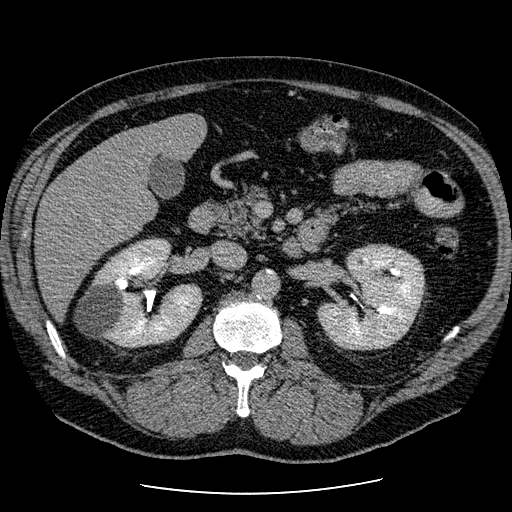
Picture 1: Axial slice of a contrast-enhanced CT (delayed phase), soft-tissue window (W 360, L 60).
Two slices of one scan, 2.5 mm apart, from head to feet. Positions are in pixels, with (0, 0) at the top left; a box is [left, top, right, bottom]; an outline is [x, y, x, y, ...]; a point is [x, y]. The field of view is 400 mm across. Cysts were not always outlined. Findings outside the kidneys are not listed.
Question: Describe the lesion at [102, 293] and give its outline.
Answer: Cyst in the middle part of the right kidney, 48 × 36 mm, averaging 15 HU; outline [112, 282, 123, 296, 122, 315, 115, 327, 103, 336, 89, 338, 79, 331, 73, 319, 78, 301, 89, 286].
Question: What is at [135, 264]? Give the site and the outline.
Answer: Right kidney; outline [151, 237, 166, 239, 171, 245, 170, 253, 176, 256, 184, 272, 176, 274, 167, 272, 161, 276, 157, 283, 157, 291, 150, 314, 156, 313, 163, 296, 180, 283, 192, 283, 200, 287, 202, 295, 201, 305, 191, 323, 171, 341, 139, 347, 118, 346, 102, 337, 119, 321, 125, 305, 124, 296, 114, 282, 92, 284, 92, 280, 109, 256, 136, 241].
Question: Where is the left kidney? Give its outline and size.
Answer: Outline [369, 244, 385, 244, 416, 256, 423, 269, 424, 292, 413, 322, 395, 344, 380, 348, 350, 349, 339, 347, 329, 339, 318, 320, 317, 312, 324, 302, 333, 300, 328, 294, 329, 288, 347, 300, 349, 304, 355, 305, 358, 313, 362, 313, 358, 304, 349, 297, 351, 288, 342, 281, 336, 283, 333, 282, 340, 270, 346, 269, 346, 259, 349, 252], 94 mm in long axis.
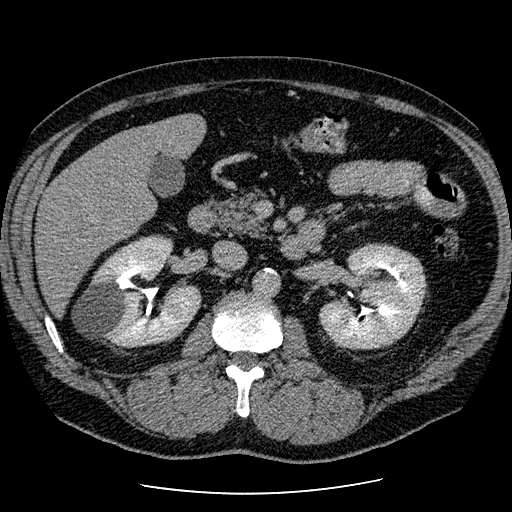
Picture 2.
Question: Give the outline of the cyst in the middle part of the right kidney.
Answer: Outline [112, 281, 125, 296, 125, 312, 118, 326, 105, 336, 88, 339, 77, 331, 71, 316, 73, 307, 89, 285], 50 × 38 mm, averaging 15 HU.
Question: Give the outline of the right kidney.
Answer: Outline [158, 234, 167, 237, 173, 244, 172, 253, 180, 259, 185, 273, 172, 273, 166, 265, 153, 280, 147, 281, 138, 277, 132, 280, 144, 287, 158, 284, 153, 315, 157, 315, 158, 303, 168, 290, 184, 277, 187, 284, 198, 288, 200, 306, 180, 335, 170, 341, 137, 347, 117, 346, 104, 337, 120, 322, 127, 309, 126, 296, 115, 282, 103, 280, 90, 284, 92, 277, 112, 252, 140, 237].
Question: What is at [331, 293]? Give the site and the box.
Answer: Left kidney (part 1 of 2), 7 × 5 mm; box [328, 290, 336, 296].
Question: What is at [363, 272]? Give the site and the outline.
Answer: Left kidney (part 2 of 2), 94 mm in long axis; outline [378, 243, 394, 246, 419, 258, 425, 276, 425, 293, 415, 321, 403, 336, 388, 346, 356, 349, 337, 346, 329, 339, 320, 323, 319, 313, 326, 302, 344, 295, 347, 290, 354, 293, 346, 285, 334, 282, 341, 269, 348, 268, 347, 260, 350, 252, 367, 244].